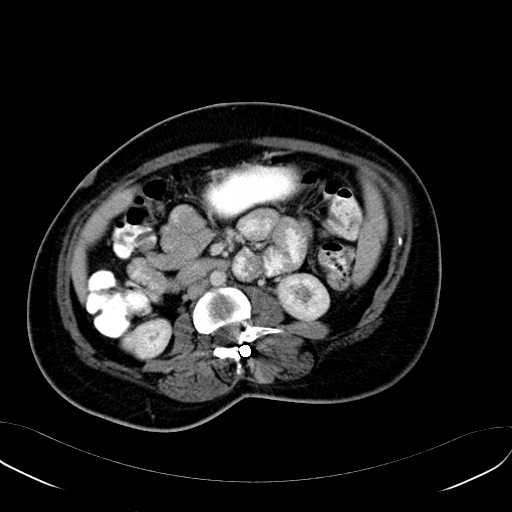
Picture 1: Venous-phase CT, axial slice, soft-tissue window (W 400, L 90).
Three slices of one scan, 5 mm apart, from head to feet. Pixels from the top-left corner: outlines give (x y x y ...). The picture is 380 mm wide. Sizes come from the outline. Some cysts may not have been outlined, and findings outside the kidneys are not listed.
FINDINGS:
1. The right kidney is seen (41 × 28 mm); outline (157 318 165 319 169 322 171 327 169 341 163 351 157 356 148 359 139 359 121 348 120 341 137 325).
2. The left kidney is seen (41 × 33 mm); outline (303 273 316 278 328 294 329 303 326 311 318 317 309 320 299 319 287 312 278 298 276 290 278 284 284 277).
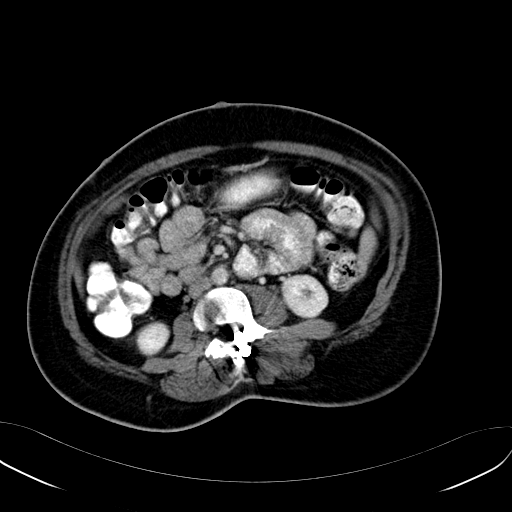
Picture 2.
FINDINGS:
1. The picture shows the right kidney, 29 mm in long axis; outline (153 322 164 323 169 330 169 334 164 347 157 353 152 355 144 355 139 353 135 342 136 331 141 327).
2. The left kidney is seen (37 × 30 mm); outline (295 275 308 275 314 278 322 286 327 295 326 306 315 316 303 317 296 314 288 307 282 295 281 288 285 278).
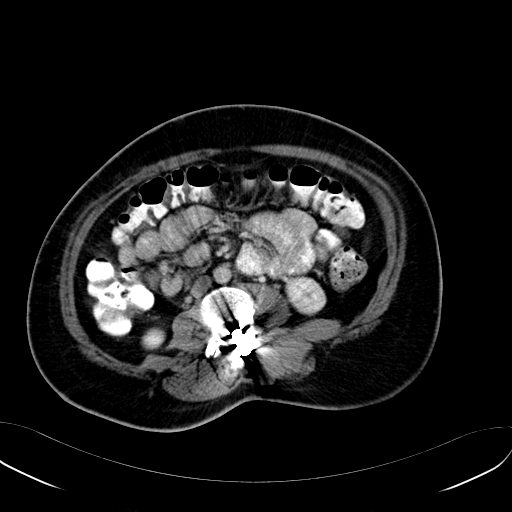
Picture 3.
FINDINGS:
1. The right kidney is seen (20 mm in long axis); outline (155 327 163 329 164 339 158 348 143 348 141 343 143 333).
2. Left kidney: 33 mm in long axis; outline (305 277 316 281 323 290 325 297 325 302 322 308 310 314 299 311 290 303 287 296 286 284 287 280 292 278).